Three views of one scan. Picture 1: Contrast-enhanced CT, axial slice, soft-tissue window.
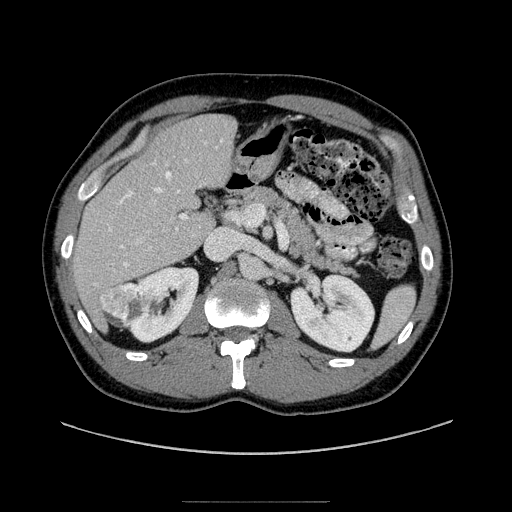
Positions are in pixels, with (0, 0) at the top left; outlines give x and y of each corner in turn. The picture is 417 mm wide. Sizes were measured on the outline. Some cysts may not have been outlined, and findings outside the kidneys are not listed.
The picture shows the region outlined for the tumor in the right kidney, <outline>132 283 140 288 147 302 145 312 131 323 117 326 106 319 100 306 99 296 106 288</outline>. The right kidney is seen (74 mm in long axis); <outline>167 267 194 269 198 275 196 293 191 308 179 326 151 342 141 342 124 326 141 317 148 302 140 288 133 283</outline>. Left kidney: 71 × 58 mm; <outline>333 274 353 280 366 292 374 309 374 318 363 342 354 350 344 352 311 339 295 319 290 299 293 289 298 287 308 289</outline>.
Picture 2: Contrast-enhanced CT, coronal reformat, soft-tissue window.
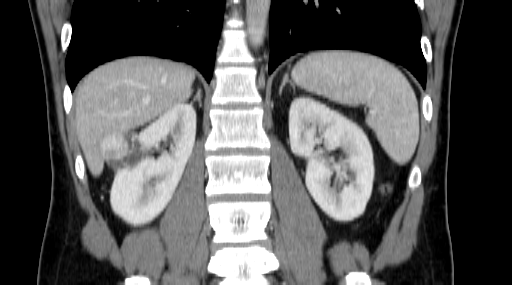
The picture shows the region outlined for the tumor in the right kidney, <outline>116 132 135 132 147 148 145 158 133 168 119 168 115 171 109 167 101 155 99 142 106 135</outline>. Right kidney: <outline>176 104 190 104 196 113 192 152 171 198 150 222 140 226 125 222 111 207 110 190 115 172 120 169 133 168 145 158 148 148 138 133</outline>. The left kidney is seen (110 × 61 mm); <outline>303 95 314 98 353 120 366 135 373 153 372 189 363 213 344 223 328 216 314 200 305 183 307 162 302 157 292 152 289 143 288 110 294 98</outline>.
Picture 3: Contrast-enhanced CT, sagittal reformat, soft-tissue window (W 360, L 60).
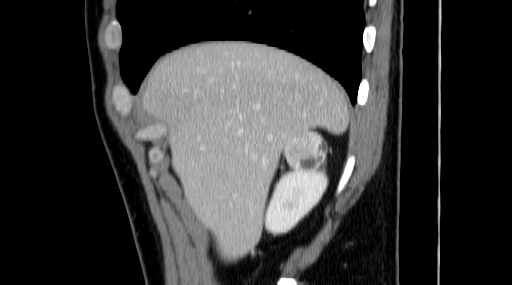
Right kidney: 69 × 36 mm; <outline>291 166 308 172 321 166 326 175 327 185 314 207 287 232 275 235 265 228 265 216 275 184 282 175 290 170</outline>. The region outlined for the tumor in the right kidney is seen; <outline>302 132 317 132 323 137 326 145 325 160 323 164 308 171 304 168 295 168 288 164 284 154 286 141</outline>.
The tumor in the right kidney proved to be renal cell carcinoma of the clear cell type.